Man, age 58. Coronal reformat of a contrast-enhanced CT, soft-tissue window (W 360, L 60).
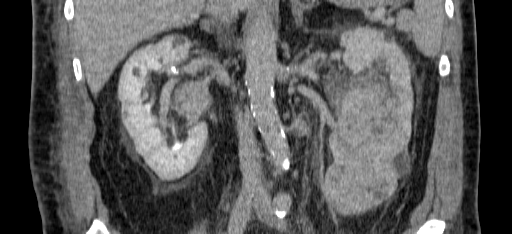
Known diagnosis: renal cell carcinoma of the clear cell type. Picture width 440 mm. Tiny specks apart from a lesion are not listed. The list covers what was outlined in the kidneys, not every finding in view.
- Cyst in the right kidney: 1.0 × 0.8 cm
- Right kidney: 12.7 cm in long axis
- Right renal cyst: 1.2 × 0.8 cm
- Edge of the right renal mass: 4.0 × 3.6 cm
- Left kidney (part 1 of 2)
- Left kidney (part 2 of 2)
- Left renal cyst or adjoining cysts (no. 1): 12.3 × 7.1 cm
- Left renal cyst (no. 2): 1.3 × 1.1 cm, about 10 HU